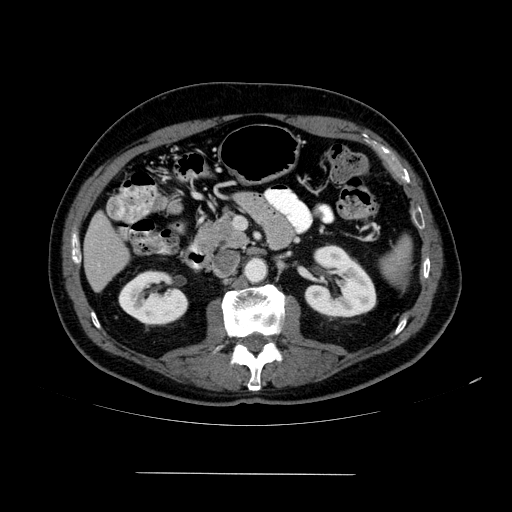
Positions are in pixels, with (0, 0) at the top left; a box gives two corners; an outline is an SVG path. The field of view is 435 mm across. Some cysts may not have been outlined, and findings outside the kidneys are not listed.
The picture shows the right kidney, 60 × 47 mm; outline M151 270L170 275L174 286L184 292L187 299L184 315L166 324L150 325L125 312L118 302L119 293L125 283L140 273Z. The picture shows the left kidney (part 1 of 2), 8 mm in long axis; box x1=318 y1=271 x2=323 y2=279. The left kidney (part 2 of 2) is seen (69 × 55 mm, averaging 200 HU); outline M335 245L364 269L375 293V304L371 310L351 316H333L318 312L307 304L305 290L313 284L324 285L333 295L341 293L340 276L333 268H321L314 259V253L318 248Z.
Contrast-enhanced CT, axial slice, soft-tissue window (W 400, L 90).